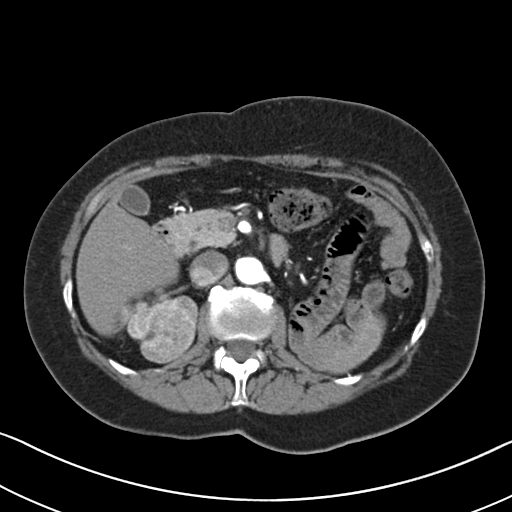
Picture 1: Axial slice of a contrast-enhanced CT (arterial phase), soft-tissue window.
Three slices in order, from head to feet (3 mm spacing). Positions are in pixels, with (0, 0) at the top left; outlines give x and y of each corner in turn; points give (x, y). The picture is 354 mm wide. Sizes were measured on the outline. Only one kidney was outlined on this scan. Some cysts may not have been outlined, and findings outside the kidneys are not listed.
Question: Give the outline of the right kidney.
Answer: <outline>164 295 173 298 155 306 141 318 140 343 130 336 124 320 127 316 124 310 140 300 151 302</outline>.
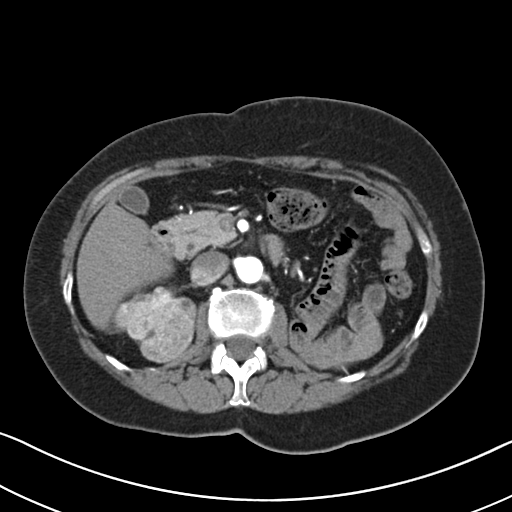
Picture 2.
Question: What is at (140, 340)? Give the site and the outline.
Answer: Right kidney (part 1 of 2); <outline>138 322 140 325 142 323 143 325 143 327 140 329 139 335 141 340 139 344 129 337 125 331 128 330 131 332 132 324</outline>.
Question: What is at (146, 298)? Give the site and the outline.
Answer: Right kidney (part 2 of 2); <outline>157 286 170 288 178 297 143 316 132 315 118 308 133 296 149 292</outline>.
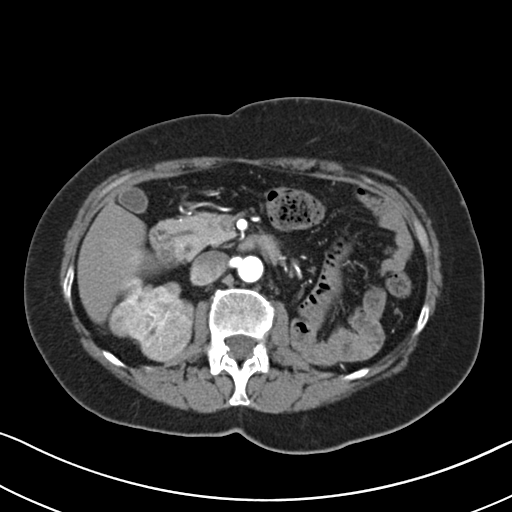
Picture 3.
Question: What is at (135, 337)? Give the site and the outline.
Answer: Right kidney (part 1 of 2); <outline>135 335 140 336 141 339 140 346 128 336</outline>.
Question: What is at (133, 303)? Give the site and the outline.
Answer: Right kidney (part 2 of 2); <outline>133 278 153 286 173 282 178 285 169 284 170 290 177 293 179 287 181 299 151 316 141 316 126 305 114 308 126 294 128 283</outline>.